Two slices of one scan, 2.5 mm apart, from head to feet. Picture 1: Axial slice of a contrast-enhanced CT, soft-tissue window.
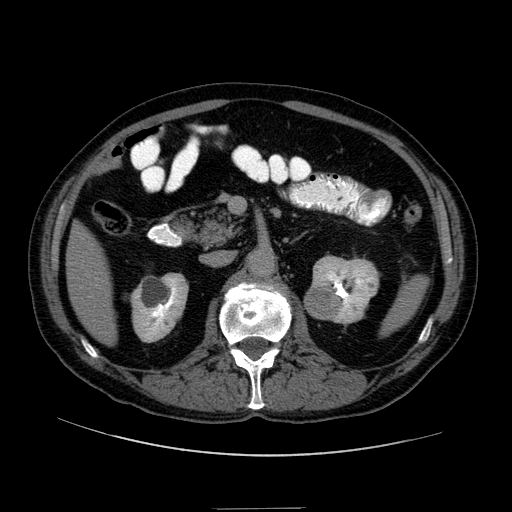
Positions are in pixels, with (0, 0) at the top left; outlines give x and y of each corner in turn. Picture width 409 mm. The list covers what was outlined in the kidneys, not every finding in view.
FINDINGS:
1. A cyst in the upper pole of the right kidney is seen (26 mm in long axis); <outline>146 277 158 278 169 289 167 299 153 307 145 307 141 298 142 282</outline>.
2. The picture shows the right kidney, <outline>168 272 180 272 189 286 181 317 174 329 160 340 150 343 141 341 134 332 131 321 132 290 147 274 159 277</outline>.
3. The picture shows a left renal mass, 31 mm in long axis; <outline>315 285 326 285 332 289 336 296 340 300 340 306 337 314 329 319 318 319 315 318 306 312 303 304 303 298 305 292 310 286</outline>.
4. The picture shows the left kidney, 60 × 46 mm; <outline>328 254 347 259 359 257 375 265 379 273 379 284 364 316 358 321 344 325 329 320 337 314 341 302 328 285 310 286 313 266 319 258</outline>.
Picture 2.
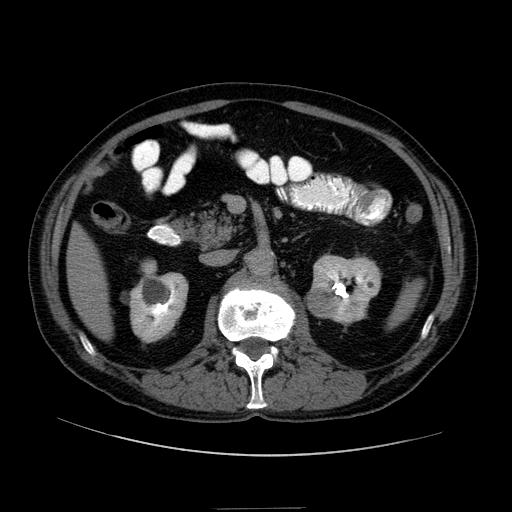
FINDINGS:
1. The picture shows a cyst in the upper pole of the right kidney, 24 × 22 mm; <outline>146 278 153 278 160 281 166 285 168 290 167 298 152 305 147 305 142 298 143 280</outline>.
2. The picture shows the right kidney, <outline>147 258 156 261 157 274 179 272 188 283 185 307 173 330 164 338 149 343 141 342 132 331 129 292 142 276 140 262</outline>.
3. Left renal mass: 28 × 24 mm; <outline>322 287 330 290 337 301 337 307 331 317 317 317 308 311 304 299 310 288</outline>.
4. The picture shows the left kidney, 61 × 52 mm; <outline>332 254 350 258 360 255 375 261 381 272 380 286 376 296 368 303 365 317 346 326 328 318 335 313 338 300 329 288 311 286 313 266 320 256</outline>.